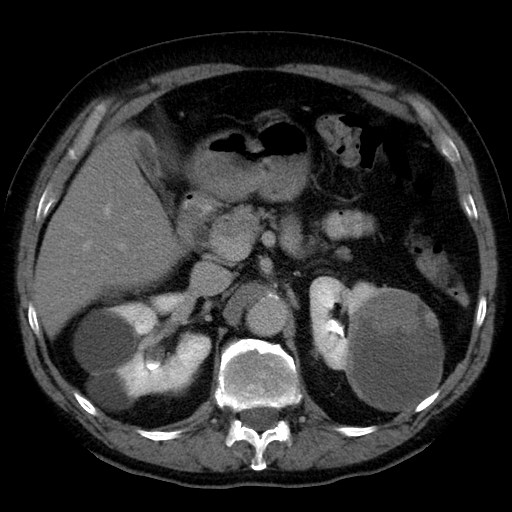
Picture 1: Contrast-enhanced CT (delayed phase), axial slice, soft-tissue window.
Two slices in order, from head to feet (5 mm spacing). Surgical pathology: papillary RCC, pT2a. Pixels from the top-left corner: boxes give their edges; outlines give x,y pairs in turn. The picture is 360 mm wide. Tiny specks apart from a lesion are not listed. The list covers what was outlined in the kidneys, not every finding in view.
| Finding | Details | Position |
|---|---|---|
| Right kidney | – | outline (167,292,181,293,183,303,191,309,189,316,192,321,178,326,171,338,164,339,166,343,166,351,172,351,179,334,189,328,193,332,209,336,211,342,210,351,187,388,176,393,150,394,134,399,129,395,126,381,118,370,130,361,134,354,136,333,133,326,124,317,108,307,130,301,145,301,151,296) |
| Left kidney | – | outline (323,275,334,276,349,288,359,280,386,287,368,295,352,312,343,370,327,367,312,342,308,290,312,280) |
| Mass in the left kidney | 89 × 72 mm | outline (385,288,414,293,431,308,438,322,444,351,441,378,436,388,409,411,382,410,359,399,344,370,352,314,368,295) |
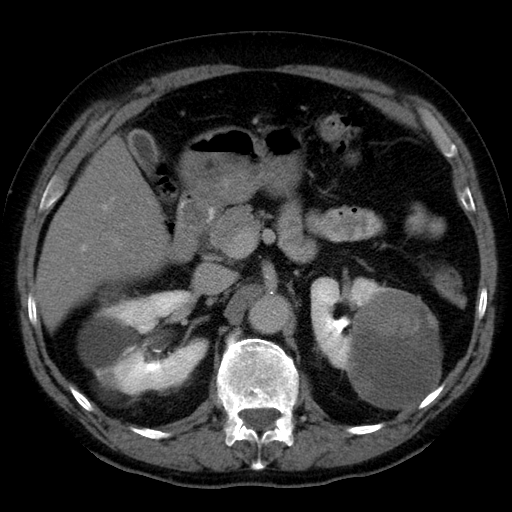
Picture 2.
| Finding | Details | Position |
|---|---|---|
| Right kidney (part 1 of 2) | 6 × 5 mm | box (left=94, top=370, right=100, bottom=378) |
| Right kidney (part 2 of 2) | 86 mm in long axis | outline (174,289,189,291,194,302,187,318,194,325,190,336,208,339,208,347,205,357,189,379,180,386,157,391,149,390,137,395,124,394,118,387,113,368,131,346,135,335,131,328,115,318,102,314,102,309,142,294) |
| Left kidney | – | outline (322,276,331,276,340,283,343,276,352,279,363,276,389,287,372,293,354,312,348,334,344,370,334,367,328,362,318,347,312,330,310,285,314,279) |
| Mass in the left kidney | 87 mm in long axis | outline (392,288,419,295,437,321,442,352,441,375,435,388,412,409,385,409,360,398,346,370,348,339,355,312,372,293) |